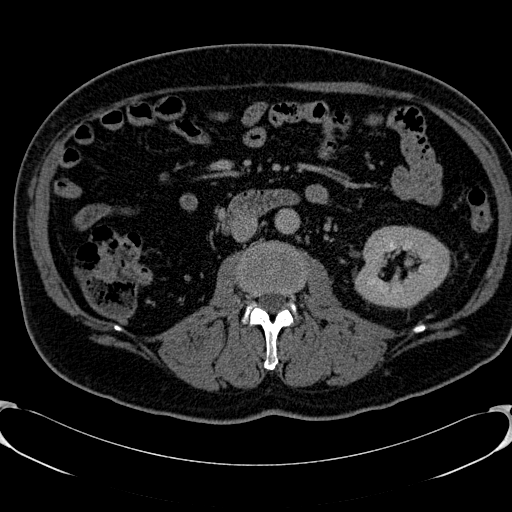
Picture 1: Axial slice of a venous-phase CT, soft-tissue window (W 450, L 110).
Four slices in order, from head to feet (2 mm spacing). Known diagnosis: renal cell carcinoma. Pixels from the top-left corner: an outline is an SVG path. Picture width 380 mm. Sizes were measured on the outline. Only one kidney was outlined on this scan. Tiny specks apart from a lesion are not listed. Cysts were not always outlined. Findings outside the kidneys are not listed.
The picture shows the left kidney, 75 × 63 mm, about 115 HU; outline M400 225L421 229L435 235L449 251L450 266L444 281L408 308L387 307L369 302L355 288L354 279L365 265L363 251L372 232L383 226Z.
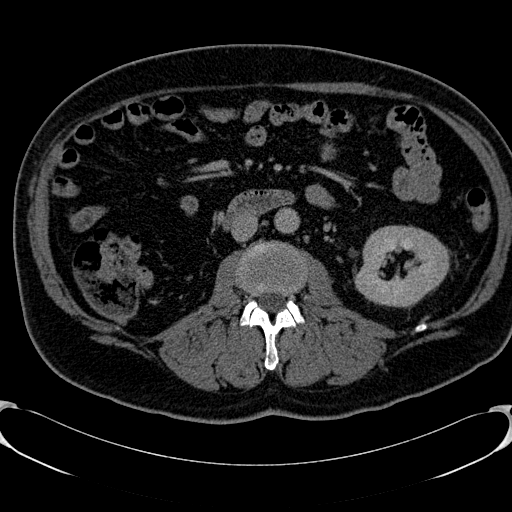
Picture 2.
Left kidney: 74 × 63 mm, averaging 115 HU; outline M409 225L420 228L437 237L448 250L449 269L444 279L436 289L408 307L375 303L366 299L355 285V276L363 265L362 253L367 238L373 231L383 226Z.
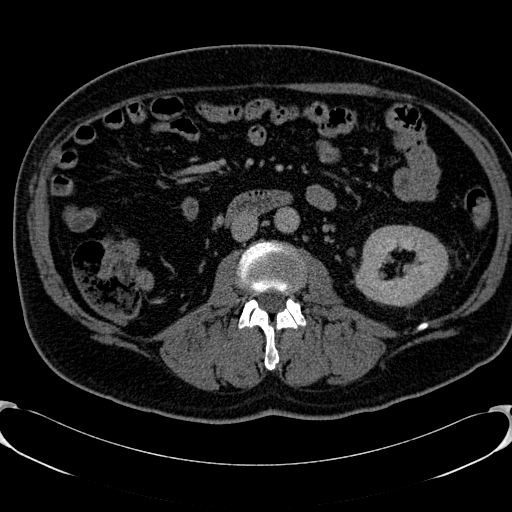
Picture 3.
The left kidney is seen (73 mm in long axis, about 120 HU); outline M400 224L419 227L435 234L447 251L448 268L442 280L411 305H390L372 300L355 283V274L361 265L366 240L374 230L386 225Z.
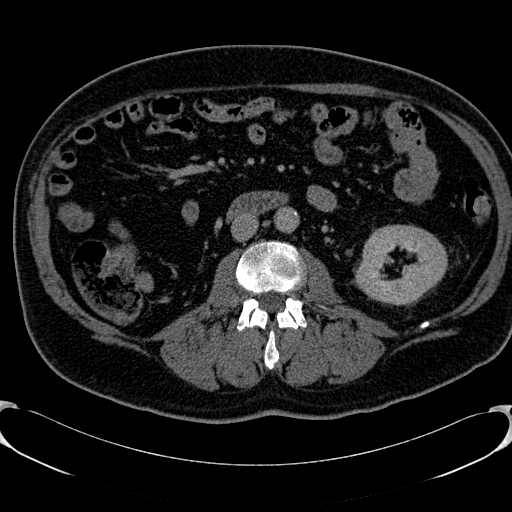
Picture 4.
The picture shows the left kidney, 72 × 62 mm, mean 115 HU; outline M386 225H412L438 237L447 255V269L441 281L416 301L406 305L372 299L358 288L355 280L366 240L374 229Z.